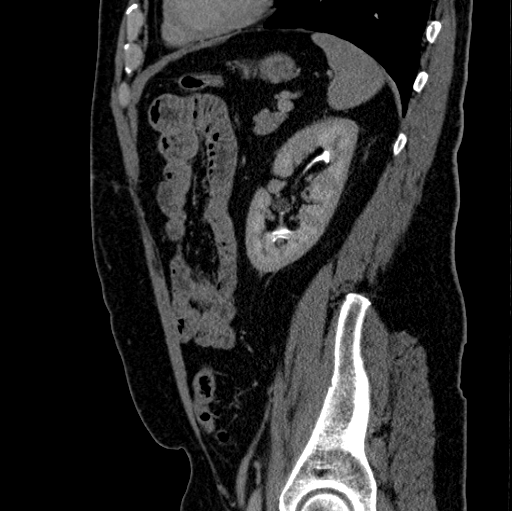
Sagittal reformat of a contrast-enhanced CT (delayed phase), soft-tissue window (W 450, L 110).
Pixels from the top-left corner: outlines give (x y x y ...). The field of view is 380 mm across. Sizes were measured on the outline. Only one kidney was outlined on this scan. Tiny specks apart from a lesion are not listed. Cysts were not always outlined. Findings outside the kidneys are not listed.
Left kidney: about 110 HU; outline (325 116 355 122 359 128 349 173 338 204 324 232 308 251 295 261 275 272 261 273 251 263 245 243 246 223 254 194 257 190 265 188 271 179 285 180 286 183 280 191 281 197 289 203 292 195 294 200 285 213 283 222 293 230 298 222 290 217 296 215 298 207 305 203 301 195 308 183 305 177 318 173 326 167 323 163 316 162 299 176 312 157 321 152 322 148 318 146 303 158 302 162 291 175 281 178 272 170 277 151 298 130).